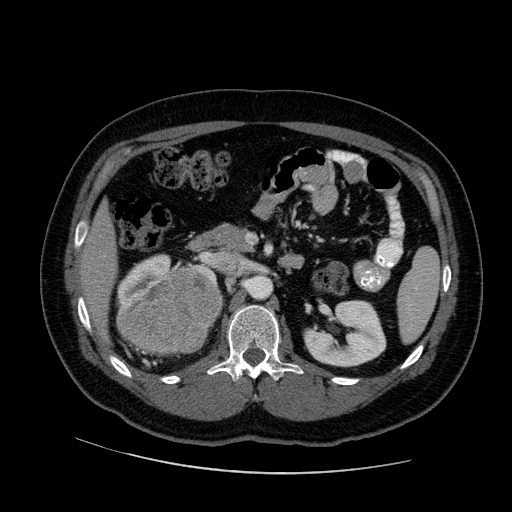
Picture 1: Axial slice of a contrast-enhanced CT, soft-tissue window. 412 mm wide.
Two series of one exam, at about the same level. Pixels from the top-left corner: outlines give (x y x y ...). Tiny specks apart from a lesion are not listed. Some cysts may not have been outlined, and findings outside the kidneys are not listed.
The picture shows the right kidney (part 1 of 2), outline (154 254 167 254 171 258 172 265 178 262 181 264 171 268 155 284 140 292 130 304 119 307 117 285 135 263). Right kidney (part 2 of 2): outline (186 264 199 264 210 268 215 274 217 286 201 277 194 268). The region outlined for the tumor in the right kidney is seen; outline (184 265 193 268 200 277 218 287 223 300 222 308 204 343 196 351 162 356 146 353 123 340 117 330 118 308 130 304 136 296 174 267). The left kidney is seen (68 mm in long axis); outline (352 300 370 304 377 314 385 339 385 348 377 357 348 366 323 363 312 357 303 337 305 328 327 333 336 343 345 345 346 336 353 329 337 320 336 306).
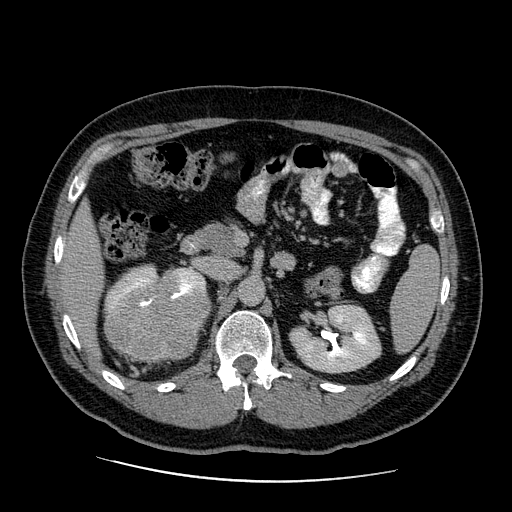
Picture 2: Delayed-phase CT, axial slice, soft-tissue window (W 360, L 60). 397 mm wide.
The right kidney (part 1 of 2) is seen; outline (141 264 154 264 159 278 133 288 111 309 104 310 107 289 122 273). The right kidney (part 2 of 2) is seen; outline (178 267 191 267 204 277 206 283 206 291 190 276 183 274 181 271 168 269). The region outlined for the tumor in the right kidney is seen; outline (167 270 190 276 206 292 211 304 190 356 154 363 136 361 109 345 104 335 104 311 112 309 133 288 155 280). The picture shows the left kidney, 74 × 54 mm; outline (338 305 354 305 364 308 381 347 380 355 366 367 331 373 312 369 298 357 288 337 291 329 307 325 312 335 319 337 321 328 316 326 316 321 329 308).
The tumor in the right kidney proved to be clear cell RCC.